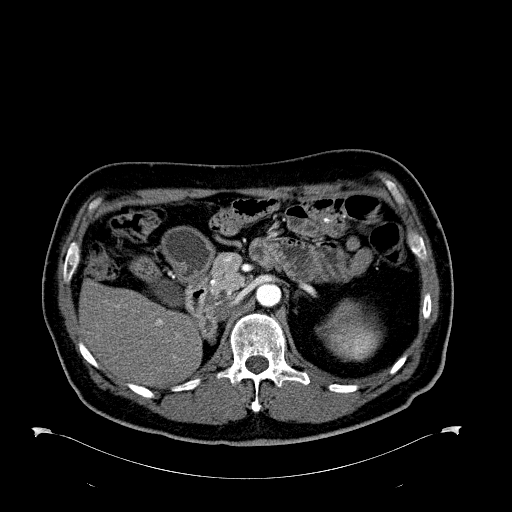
Picture 1: Arterial-phase CT, axial slice, soft-tissue window (W 300, L 70).
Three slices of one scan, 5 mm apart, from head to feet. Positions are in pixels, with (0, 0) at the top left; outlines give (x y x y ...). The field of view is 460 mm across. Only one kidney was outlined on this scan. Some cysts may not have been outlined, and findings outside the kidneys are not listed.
The picture shows the left kidney, 62 mm in long axis; outline (344 299 356 301 362 318 375 322 382 331 380 346 373 356 363 361 342 361 332 355 316 334 315 326 320 325).
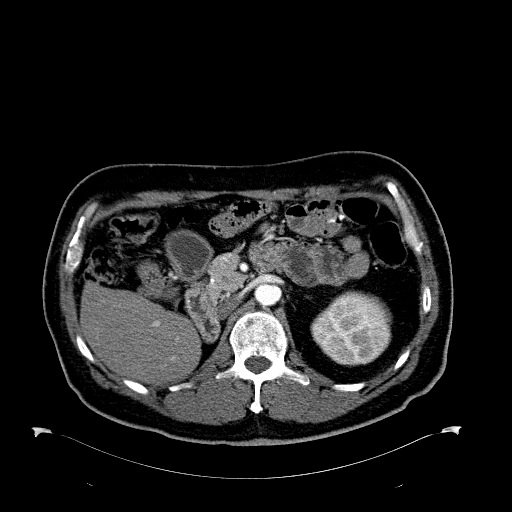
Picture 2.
The picture shows the left kidney, 75 × 67 mm, averaging 115 HU; outline (347 291 360 291 376 296 385 303 391 314 391 337 386 349 373 360 355 365 341 364 326 356 314 341 310 327 316 315 333 298).
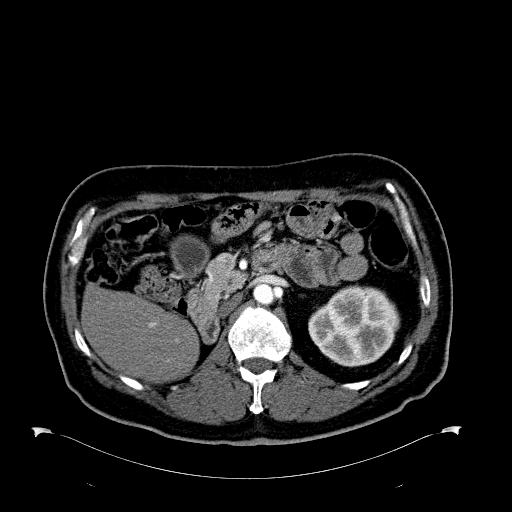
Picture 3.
Left kidney: 84 × 72 mm; outline (348 286 369 286 385 292 394 303 400 324 391 345 375 361 359 366 344 366 321 353 311 339 308 321 311 313 325 304 337 291).